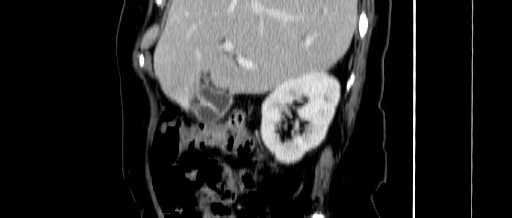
Sagittal reformat of a contrast-enhanced CT, soft-tissue window (W 300, L 70).
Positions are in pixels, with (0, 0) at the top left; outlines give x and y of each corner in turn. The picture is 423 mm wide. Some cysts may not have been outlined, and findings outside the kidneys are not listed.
- Right kidney: 85 × 59 mm; <outline>303 73 329 73 339 82 339 100 324 138 317 147 307 152 297 162 279 162 261 138 261 107 263 101 286 79 294 79</outline>